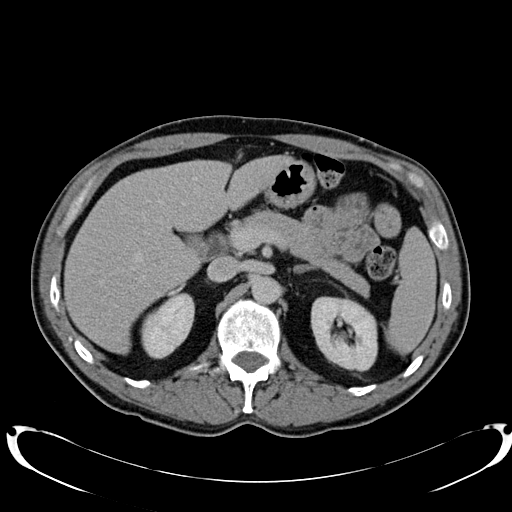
Picture 1: Contrast-enhanced CT (venous phase), axial slice, soft-tissue window (W 350, L 50).
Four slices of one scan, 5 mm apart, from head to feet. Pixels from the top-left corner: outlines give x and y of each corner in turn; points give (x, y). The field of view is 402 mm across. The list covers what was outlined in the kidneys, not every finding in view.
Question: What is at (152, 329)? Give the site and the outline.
Answer: Right kidney, 58 mm in long axis, mean 125 HU; <outline>173 294 189 294 193 299 195 311 186 338 174 351 162 358 149 356 141 343 140 329 144 316</outline>.
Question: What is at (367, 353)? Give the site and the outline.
Answer: Left kidney, 70 × 50 mm, mean 115 HU; <outline>321 296 349 298 360 304 373 314 376 323 377 351 373 365 369 369 361 372 345 369 328 361 319 350 310 326 310 311 316 298</outline>.
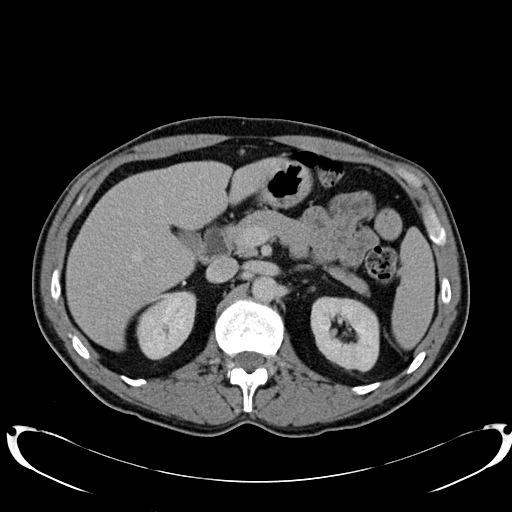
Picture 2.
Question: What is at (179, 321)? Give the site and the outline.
Answer: Right kidney, 62 × 41 mm, mean 120 HU; <outline>178 290 192 292 196 298 195 315 186 340 175 351 162 358 146 357 139 347 137 335 140 314 165 293</outline>.
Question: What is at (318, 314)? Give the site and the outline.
Answer: Left kidney, 70 × 53 mm, mean 120 HU; <outline>323 296 350 298 373 310 378 323 379 341 376 360 369 370 363 372 347 370 331 362 319 351 310 327 311 307 315 299</outline>.
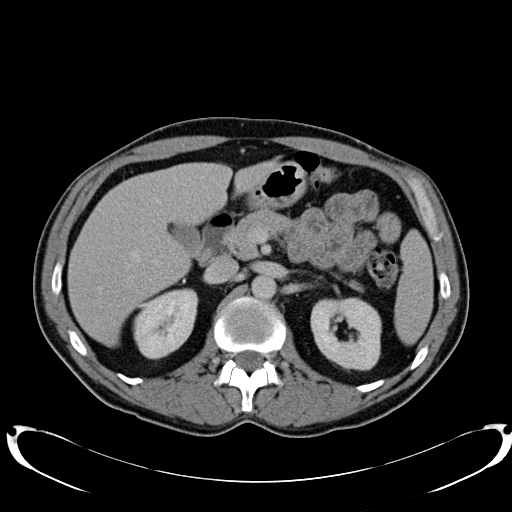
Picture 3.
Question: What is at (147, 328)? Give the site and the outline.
Answer: Right kidney, 66 mm in long axis, averaging 120 HU; <outline>193 289 198 298 193 329 187 340 175 351 157 359 142 355 133 330 134 319 142 304 169 290</outline>.
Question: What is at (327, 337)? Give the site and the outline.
Answer: Left kidney, 68 × 55 mm, averaging 115 HU; <outline>357 297 376 310 381 323 380 351 372 369 364 371 345 369 318 350 310 328 310 312 315 302 324 298</outline>.
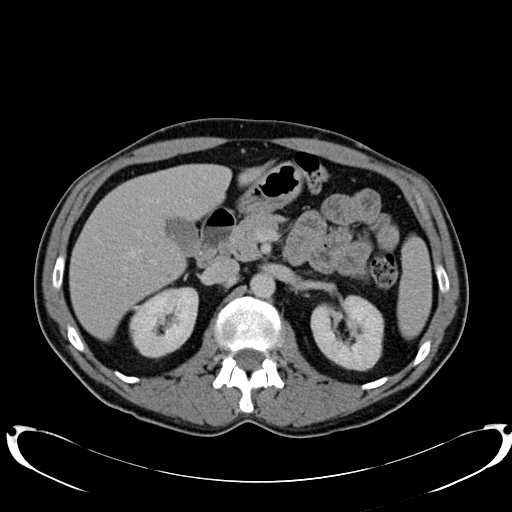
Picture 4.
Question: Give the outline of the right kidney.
Answer: <outline>164 288 194 288 198 293 199 302 194 327 189 337 178 349 159 357 141 354 134 346 129 331 130 319 135 307</outline>, 67 × 47 mm, mean 115 HU.
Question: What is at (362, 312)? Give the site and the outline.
Answer: Left kidney, 66 mm in long axis; <outline>352 294 366 299 381 312 384 324 382 350 373 368 364 371 344 368 319 350 310 328 312 310 317 305 330 303 337 306 338 297 345 298</outline>.